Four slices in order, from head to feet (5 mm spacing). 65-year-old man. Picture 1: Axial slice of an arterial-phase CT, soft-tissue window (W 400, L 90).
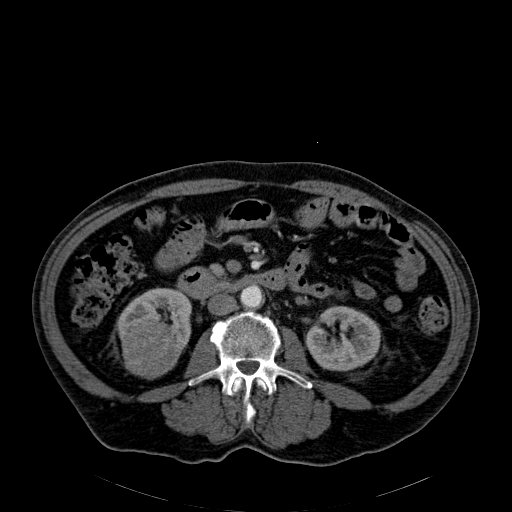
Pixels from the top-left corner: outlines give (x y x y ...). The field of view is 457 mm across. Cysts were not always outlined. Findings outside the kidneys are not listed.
FINDINGS:
1. A tumor in the right kidney is seen (5.6 × 5.3 cm); outline (146 318 170 324 176 333 181 349 172 369 152 379 129 372 124 366 121 342 132 325).
2. The picture shows the right kidney, outline (150 289 174 289 186 295 191 303 191 333 181 353 170 319 166 323 146 317 132 325 121 340 116 325 120 313 133 298).
3. The picture shows the left kidney, 6.8 cm in long axis; outline (335 306 352 308 365 313 376 322 380 331 380 343 376 355 364 365 349 370 325 369 313 358 305 342 308 330 320 313).
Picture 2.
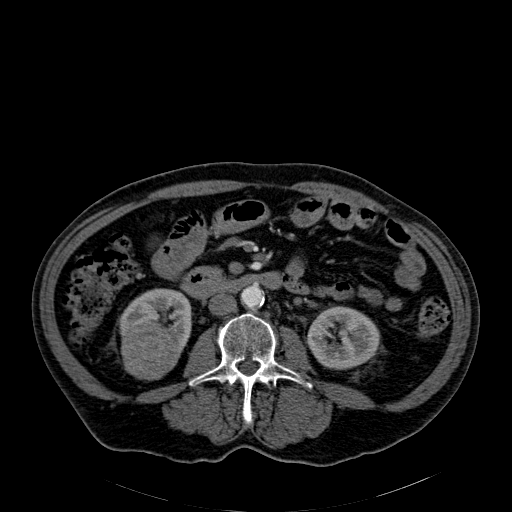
FINDINGS:
1. A tumor in the right kidney is seen (5.5 cm in long axis); outline (147 320 170 329 180 353 171 370 160 379 152 380 136 378 124 370 121 353 121 340 124 332 133 325).
2. The right kidney is seen; outline (156 288 182 292 190 303 192 324 181 352 170 329 155 320 135 324 121 336 119 318 129 302).
3. The left kidney is seen (6.5 × 5.7 cm); outline (336 306 364 313 379 332 379 343 375 355 359 365 345 369 333 369 321 365 307 342 308 329 313 320 324 310).
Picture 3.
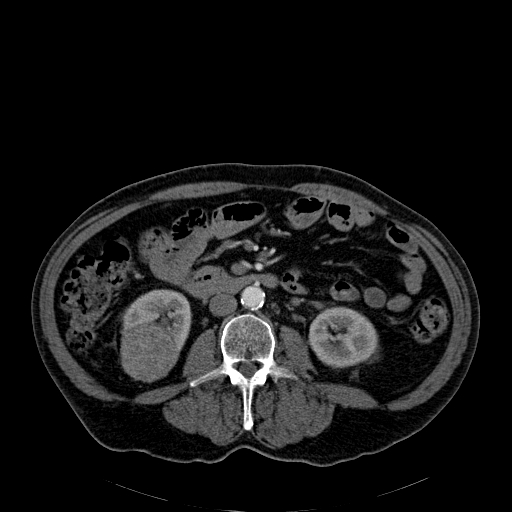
FINDINGS:
1. A tumor in the right kidney is seen (5.5 × 5.3 cm); outline (142 323 158 324 166 329 175 341 178 351 175 364 166 376 148 382 135 380 124 371 120 359 123 331).
2. Right kidney: outline (156 289 180 292 186 298 190 307 191 322 179 352 168 330 158 323 136 323 121 333 124 311 135 299).
3. Left kidney: 6.3 cm in long axis; outline (328 308 350 308 372 324 377 335 376 350 367 360 354 365 334 367 325 364 309 343 309 328 313 319).
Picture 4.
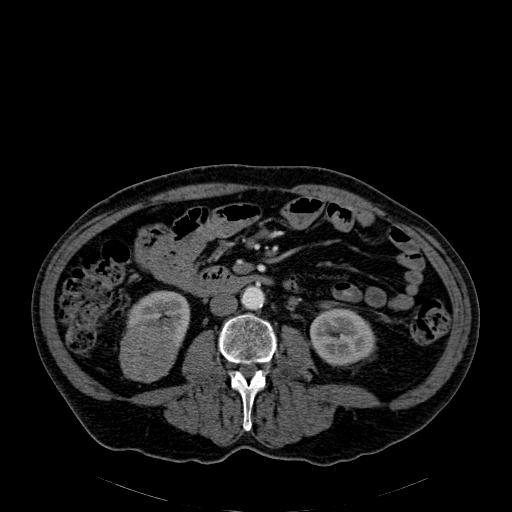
FINDINGS:
1. Tumor in the right kidney: 5.6 × 5.3 cm; outline (136 324 157 324 170 333 176 344 177 351 173 364 166 376 155 381 135 381 124 376 120 365 120 341 125 329).
2. Right kidney: outline (164 290 177 292 186 298 190 317 186 334 178 349 170 333 157 323 136 323 126 328 127 313 140 298 150 292).
3. The picture shows the left kidney, 6.2 cm in long axis; outline (335 308 354 311 370 325 375 336 375 348 364 359 347 365 331 365 313 348 310 327 320 313).
IMPRESSION: Pathology of the tumor in the right kidney: clear cell RCC.